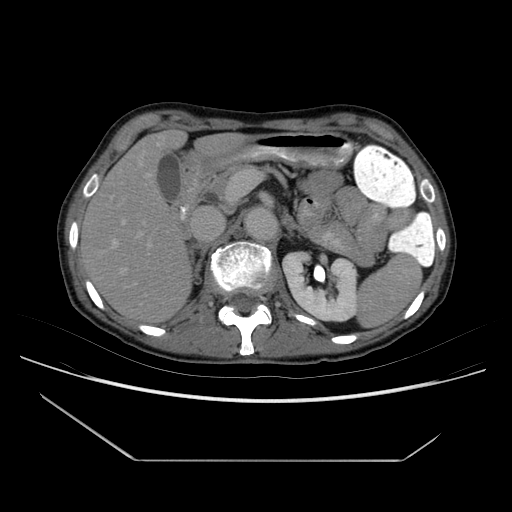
Picture 1: Axial slice of a contrast-enhanced CT, soft-tissue window.
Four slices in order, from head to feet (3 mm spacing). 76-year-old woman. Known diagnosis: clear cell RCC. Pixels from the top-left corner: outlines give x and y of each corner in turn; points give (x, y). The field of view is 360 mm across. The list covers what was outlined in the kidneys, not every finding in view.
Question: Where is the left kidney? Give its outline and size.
Answer: <outline>293 252 310 255 310 262 304 267 308 284 315 287 321 284 312 275 316 264 325 268 337 258 351 261 356 272 354 315 343 321 327 321 309 314 296 302 283 269 284 256</outline>, 6.4 × 4.7 cm.
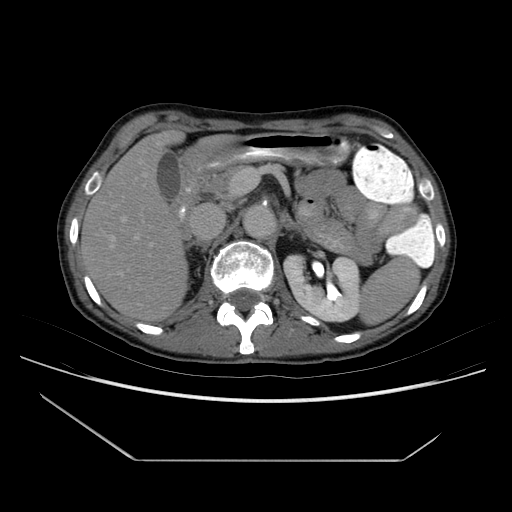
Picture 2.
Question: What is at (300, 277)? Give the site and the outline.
Answer: Left kidney, 6.3 × 4.7 cm; <outline>291 255 303 255 310 284 320 284 324 288 325 280 315 275 312 264 318 262 325 267 331 265 338 257 352 259 358 272 358 302 355 315 342 321 327 321 310 313 294 297 284 270 285 259</outline>.
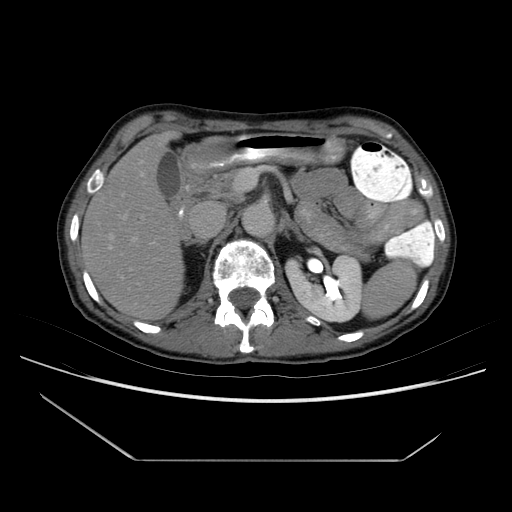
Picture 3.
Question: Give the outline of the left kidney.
Answer: <outline>340 255 356 259 361 269 361 299 355 316 344 321 328 321 304 307 295 297 285 267 289 259 299 260 306 273 317 263 331 266</outline>, 6.2 × 4.8 cm.
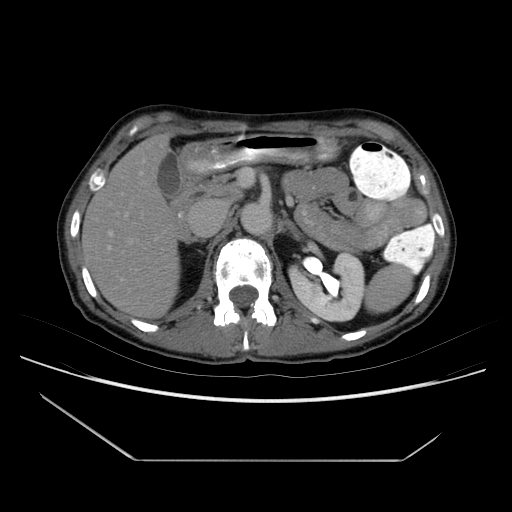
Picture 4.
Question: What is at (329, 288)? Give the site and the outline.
Answer: Left kidney, 5.8 × 4.9 cm; <outline>346 253 362 264 364 286 361 305 354 317 348 320 326 320 314 314 298 298 293 290 288 270 292 264 306 271 321 263 323 270 330 272 336 256</outline>.